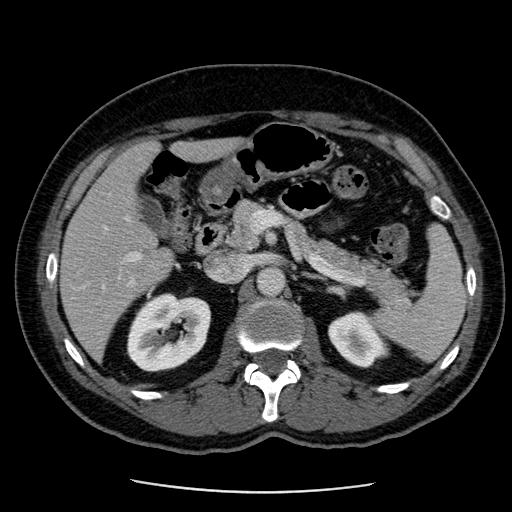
Picture 1: Contrast-enhanced CT, axial slice, soft-tissue window (W 450, L 110).
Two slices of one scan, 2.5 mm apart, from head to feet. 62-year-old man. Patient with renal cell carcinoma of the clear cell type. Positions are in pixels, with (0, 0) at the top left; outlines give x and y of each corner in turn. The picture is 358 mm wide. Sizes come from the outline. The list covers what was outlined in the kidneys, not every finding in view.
| Finding | Details | Position |
|---|---|---|
| Right kidney | 67 mm in long axis | <outline>162 294 171 294 178 298 197 297 207 301 210 322 206 340 202 349 186 363 157 371 144 370 133 363 128 353 128 337 137 312 147 301</outline> |
| Left kidney | 46 × 35 mm | <outline>351 312 365 313 386 343 387 354 367 367 349 362 329 338 328 328 332 321</outline> |
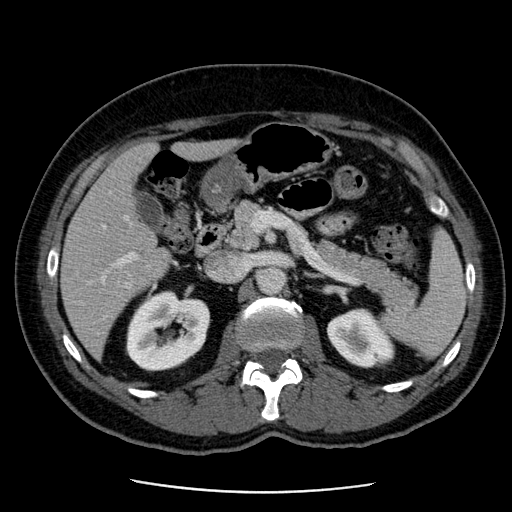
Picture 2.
| Finding | Details | Position |
|---|---|---|
| Right kidney | 66 mm in long axis | <outline>169 291 179 299 189 297 205 301 209 312 206 338 200 350 185 362 172 368 148 370 138 367 129 357 127 350 128 327 135 311 155 294</outline> |
| Left kidney | 52 mm in long axis | <outline>354 309 369 311 393 343 393 358 386 364 369 367 349 362 330 342 327 334 328 322 334 317</outline> |